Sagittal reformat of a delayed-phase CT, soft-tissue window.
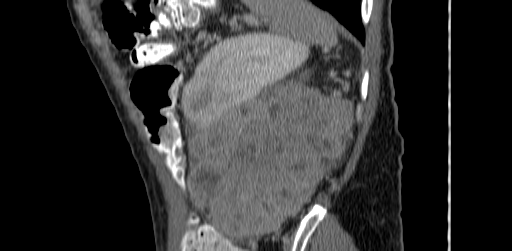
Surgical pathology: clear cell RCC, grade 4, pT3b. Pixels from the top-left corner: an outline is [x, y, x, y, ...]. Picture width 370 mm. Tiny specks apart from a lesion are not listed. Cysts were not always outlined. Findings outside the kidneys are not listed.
FINDINGS:
1. The picture shows the left kidney, outline [251, 31, 268, 31, 292, 38, 308, 47, 308, 56, 299, 68, 283, 79, 265, 85, 253, 96, 220, 105, 211, 95, 207, 94, 200, 100, 196, 110, 183, 112, 181, 98, 185, 83, 204, 54, 224, 38].
2. A left renal mass is seen (13.6 cm in long axis); outline [278, 80, 298, 80, 305, 84, 318, 88, 326, 95, 350, 100, 353, 106, 354, 121, 352, 136, 344, 155, 319, 182, 310, 201, 292, 217, 286, 218, 276, 231, 258, 238, 246, 238, 242, 243, 229, 238, 217, 229, 208, 219, 207, 210, 192, 201, 187, 183, 190, 164, 188, 139, 192, 134, 192, 126, 184, 114, 196, 110, 200, 101, 207, 95, 214, 97, 218, 105, 224, 106, 249, 98, 266, 85].